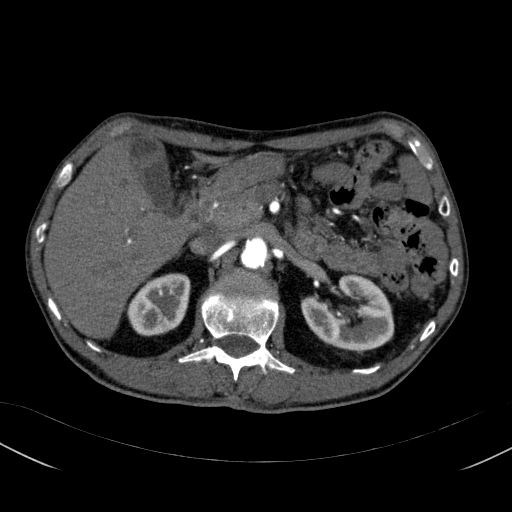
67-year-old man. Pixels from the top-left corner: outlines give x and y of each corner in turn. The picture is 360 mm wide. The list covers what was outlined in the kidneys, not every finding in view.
- Right kidney: 54 × 37 mm; <outline>165 274 187 275 190 284 189 297 180 323 173 329 155 335 142 335 134 332 127 311 135 292 149 280</outline>
- Left kidney: 69 mm in long axis; <outline>344 275 364 277 370 279 385 295 393 316 393 335 381 346 362 351 336 347 321 340 310 329 302 313 302 300 317 295 320 299 327 300 334 309 340 305 356 304 349 298 340 297 333 293 331 287 337 285 339 279</outline>
Arterial-phase CT, axial slice, soft-tissue window (W 450, L 110), mean of 3 thin slices.